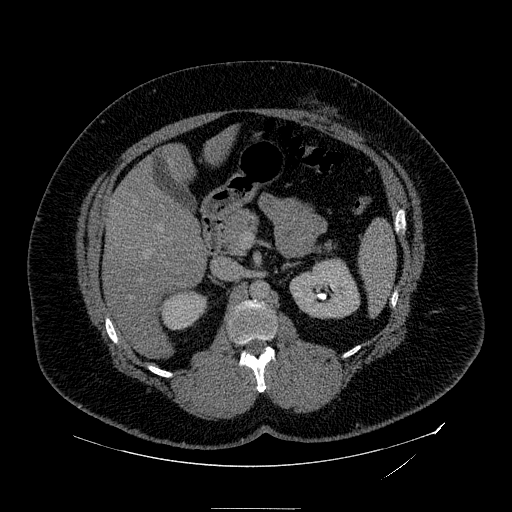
TECHNIQUE: Axial slice of a contrast-enhanced CT, soft-tissue window.
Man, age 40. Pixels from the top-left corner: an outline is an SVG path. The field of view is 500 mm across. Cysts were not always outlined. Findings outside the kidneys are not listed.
FINDINGS:
1. The picture shows the right kidney, 50 × 37 mm; outline M193 290L206 296V311L193 326L183 329L173 330L168 329L162 322L160 307L163 300L169 295Z.
2. Left kidney: 72 × 63 mm; outline M338 257L345 262L355 281L360 300L359 306L350 315L338 319L311 317L300 310L290 292V281L311 269L319 261Z.